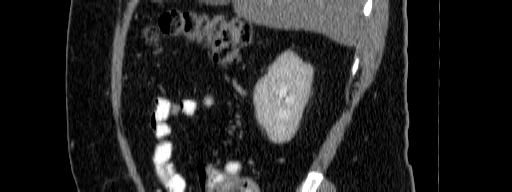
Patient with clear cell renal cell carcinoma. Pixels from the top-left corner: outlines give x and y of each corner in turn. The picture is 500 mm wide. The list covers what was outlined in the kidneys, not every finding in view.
- Right kidney: 93 × 55 mm, about 110 HU; <outline>291 49 303 60 312 65 312 88 296 133 286 142 274 142 267 137 257 122 253 93 257 80 265 74 267 66 282 51</outline>
Sagittal reformat of a contrast-enhanced CT, soft-tissue window (W 360, L 60).